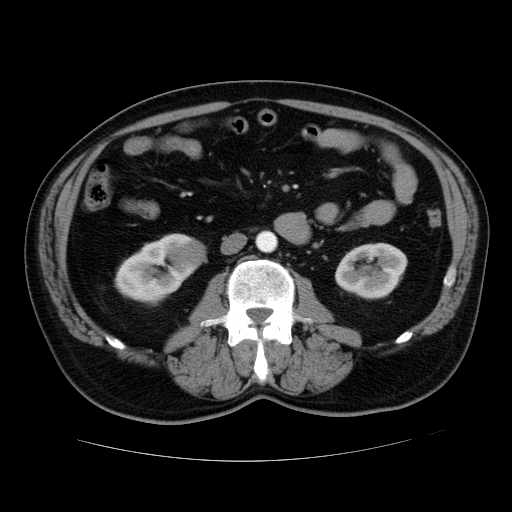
Picture 1: Axial slice of a contrast-enhanced CT, soft-tissue window (W 350, L 50).
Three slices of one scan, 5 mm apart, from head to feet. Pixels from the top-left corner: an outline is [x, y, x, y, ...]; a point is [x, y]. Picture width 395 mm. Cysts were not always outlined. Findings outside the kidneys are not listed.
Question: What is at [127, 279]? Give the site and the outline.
Answer: Right kidney, 71 × 43 mm; outline [171, 233, 192, 237, 177, 247, 173, 253, 175, 261, 179, 265, 195, 268, 176, 291, 157, 302, 145, 302, 123, 296, 117, 290, 115, 279, 119, 267, 144, 244].
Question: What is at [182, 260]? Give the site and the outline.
Answer: Region outlined for the tumor in the lower pole of the right kidney; outline [193, 238, 199, 241, 205, 247, 205, 261, 194, 268, 184, 267, 175, 261, 174, 253, 177, 247].
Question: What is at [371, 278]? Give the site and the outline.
Answer: Left kidney, 58 × 43 mm; outline [386, 243, 400, 249, 406, 260, 401, 279, 386, 296, 366, 298, 337, 285, 335, 271, 347, 252, 364, 244].
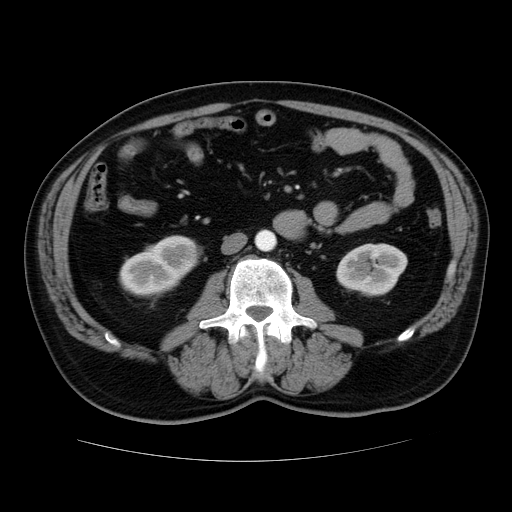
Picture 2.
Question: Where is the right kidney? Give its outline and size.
Answer: Outline [171, 235, 188, 237, 195, 242, 192, 247, 186, 248, 183, 257, 196, 263, 173, 289, 152, 296, 139, 296, 123, 289, 120, 271, 127, 259], 66 × 39 mm, averaging 95 HU.
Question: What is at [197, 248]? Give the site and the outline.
Answer: Edge of the region outlined for the tumor in the lower pole of the right kidney; outline [196, 245, 201, 247, 201, 253, 197, 261, 187, 260, 183, 257, 186, 248].
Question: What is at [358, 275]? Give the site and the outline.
Answer: Left kidney, 56 × 41 mm; outline [383, 243, 400, 249, 406, 263, 391, 290, 384, 294, 368, 296, 346, 288, 337, 281, 336, 269, 341, 258, 361, 245].
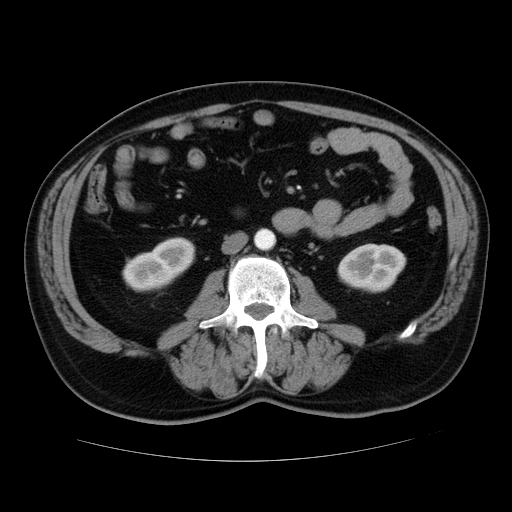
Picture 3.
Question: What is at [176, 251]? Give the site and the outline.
Answer: Right kidney, 61 × 32 mm, averaging 105 HU; outline [182, 237, 192, 241, 194, 248, 192, 263, 171, 283, 157, 290, 142, 292, 133, 290, 125, 283, 123, 268, 128, 260, 151, 251, 158, 243, 168, 238].
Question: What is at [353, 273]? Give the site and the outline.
Answer: Left kidney, 54 × 39 mm, averaging 100 HU; outline [368, 243, 393, 246, 405, 259, 393, 285, 384, 291, 374, 293, 351, 287, 340, 281, 337, 272, 339, 261, 350, 251].
Pathology of the tumor in the lower pole of the right kidney: papillary RCC.